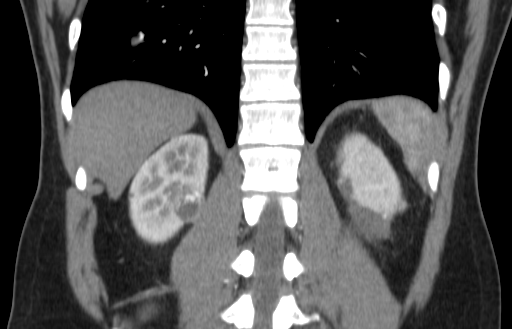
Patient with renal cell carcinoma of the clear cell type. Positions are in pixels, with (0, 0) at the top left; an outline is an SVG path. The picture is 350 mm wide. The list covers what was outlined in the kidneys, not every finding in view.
FINDINGS:
1. The picture shows the right kidney, 8.3 cm in long axis; outline M184 133L201 135L207 139L209 147V167L204 195L200 189L182 186L173 193L170 200L172 211L180 220L187 223L167 242L153 245L144 242L138 237L128 214V191L138 168L172 137Z.
2. The left kidney is seen (6.9 cm in long axis); outline M347 133H362L379 146L401 184L406 207L388 224L376 214L359 215V208L352 198L348 178L339 176L336 155L341 140Z.
Coronal reformat of an arterial-phase CT, soft-tissue window.